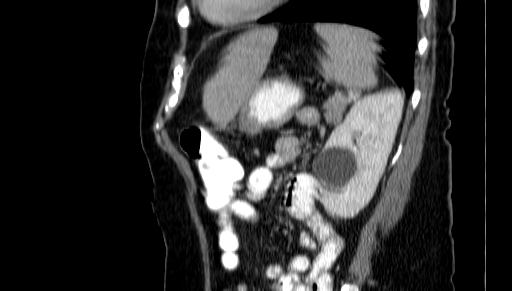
Sagittal reformat of a contrast-enhanced CT (delayed phase), soft-tissue window (W 400, L 90).
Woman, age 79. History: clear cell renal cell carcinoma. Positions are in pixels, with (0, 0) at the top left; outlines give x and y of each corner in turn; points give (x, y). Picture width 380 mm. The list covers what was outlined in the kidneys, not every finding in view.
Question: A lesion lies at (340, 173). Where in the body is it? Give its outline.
Answer: Left renal cyst, 36 × 31 mm, mean 25 HU; <outline>334 146 351 150 356 158 356 171 340 193 323 189 313 170 313 164 320 152</outline>.
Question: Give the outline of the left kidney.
Answer: <outline>384 89 397 89 403 97 402 110 391 151 372 197 354 217 330 215 319 199 319 186 326 192 341 193 357 171 355 153 347 147 335 145 325 149 326 141 332 130 345 119 355 101</outline>, mean 180 HU.